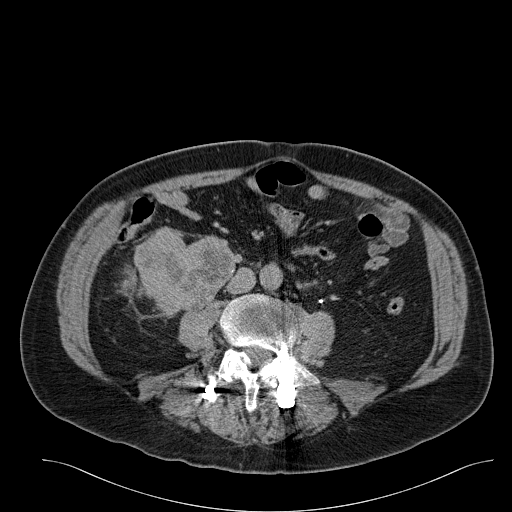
TECHNIQUE: Contrast-enhanced CT (delayed phase), axial slice, soft-tissue window (W 400, L 50).
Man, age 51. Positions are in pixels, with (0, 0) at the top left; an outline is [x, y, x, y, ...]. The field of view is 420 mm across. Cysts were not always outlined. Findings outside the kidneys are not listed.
FINDINGS:
1. A right renal mass (part 1 of 2) is seen (2.3 cm in long axis); outline [127, 265, 133, 269, 136, 282, 133, 291, 126, 292, 123, 291, 121, 284, 125, 277, 123, 270].
2. Right renal mass (part 2 of 2): 8.4 × 7.0 cm, averaging 65 HU; outline [165, 227, 176, 230, 187, 245, 205, 236, 226, 240, 235, 256, 234, 271, 214, 299, 202, 307, 181, 309, 168, 316, 156, 308, 154, 299, 140, 292, 134, 252, 136, 246, 155, 230].
IMPRESSION: Tissue diagnosis of the right renal mass: clear cell RCC.